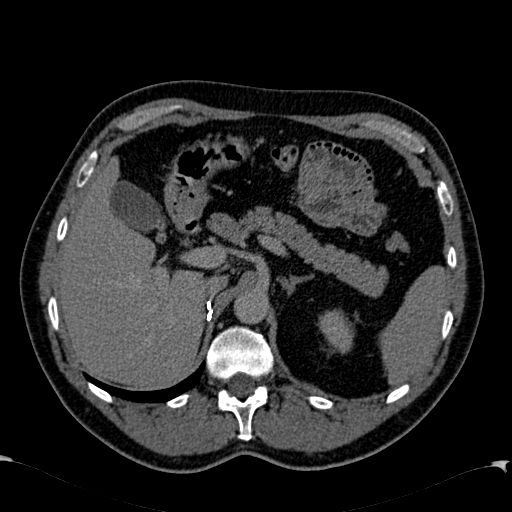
Delayed-phase CT, axial slice, soft-tissue window (W 450, L 110), mean of 3 thin slices.
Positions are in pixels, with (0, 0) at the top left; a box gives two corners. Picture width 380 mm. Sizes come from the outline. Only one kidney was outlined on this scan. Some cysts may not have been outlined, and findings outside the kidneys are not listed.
Left kidney: 3.5 cm in long axis, about 75 HU; box x1=318 y1=309 x2=354 y2=353.